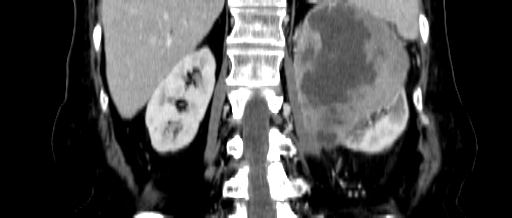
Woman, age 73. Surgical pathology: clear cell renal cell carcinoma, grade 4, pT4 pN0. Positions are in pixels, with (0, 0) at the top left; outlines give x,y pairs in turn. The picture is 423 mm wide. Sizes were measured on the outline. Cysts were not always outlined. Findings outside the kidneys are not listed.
The right kidney is seen (9.7 × 4.7 cm); outline (205,45,213,55,215,71,211,96,203,117,186,147,160,153,153,147,145,123,147,103,155,87,175,64). The picture shows the region outlined for the tumor in the left kidney, outline (321,3,347,3,387,22,408,55,408,69,403,92,389,108,375,112,367,120,361,121,350,133,344,147,340,144,330,150,323,147,317,150,307,144,308,134,303,129,295,107,297,92,292,65,294,44,299,38,299,25,313,6). The left kidney is seen; outline (404,92,408,104,406,129,388,150,381,153,365,153,345,147,350,134,361,121,367,120,375,112,389,108).
Contrast-enhanced CT, coronal reformat, soft-tissue window (W 300, L 70).